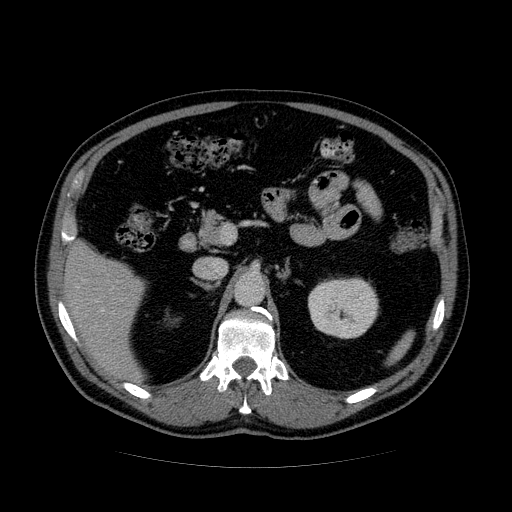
Picture 1: Venous-phase CT, axial slice, soft-tissue window (W 400, L 90).
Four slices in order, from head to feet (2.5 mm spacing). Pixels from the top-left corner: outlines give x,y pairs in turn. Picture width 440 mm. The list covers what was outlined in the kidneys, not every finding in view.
FINDINGS:
1. The picture shows the right kidney, outline (167,314,170,319,180,318,173,325,167,325,167,320,164,319).
2. The left kidney is seen (6.3 × 5.4 cm, averaging 145 HU); outline (358,277,370,282,379,300,379,308,373,324,355,338,342,339,321,332,313,325,307,299,316,285,334,278).
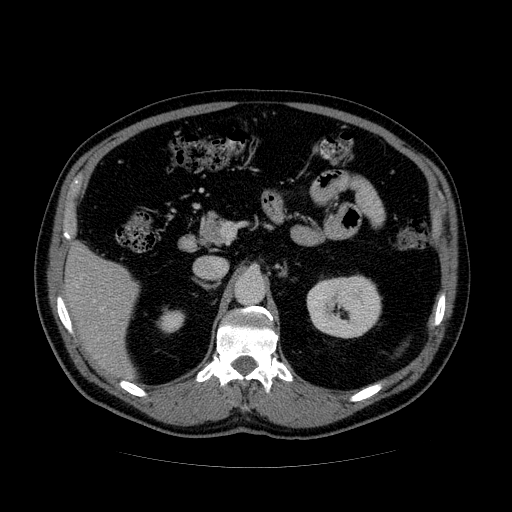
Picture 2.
FINDINGS:
1. The picture shows the right kidney, 2.6 cm in long axis, averaging 110 HU; outline (164,309,180,310,185,316,182,326,174,332,163,332,156,323).
2. The left kidney is seen (6.6 × 5.6 cm, about 140 HU); outline (353,275,370,278,380,295,381,310,376,324,358,337,341,338,321,332,312,325,306,297,319,280).
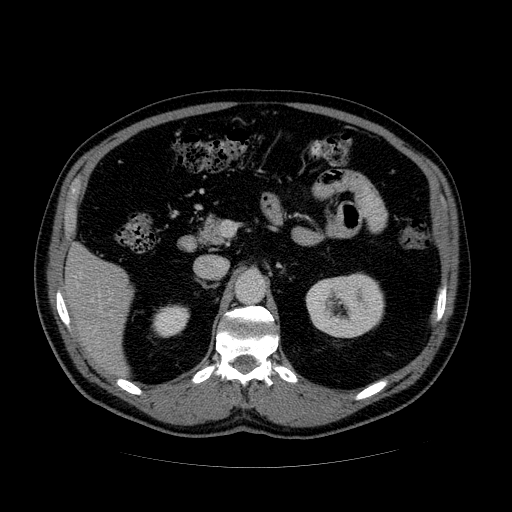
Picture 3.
FINDINGS:
1. The right kidney is seen (3.6 × 2.8 cm, mean 140 HU); outline (169,305,178,305,188,308,189,314,188,320,181,332,167,337,161,337,155,333,152,327,155,312,161,307).
2. Left kidney: 6.9 cm in long axis, averaging 135 HU; outline (358,272,378,283,384,301,383,312,379,323,368,331,353,338,341,338,323,332,312,324,306,307,306,293,319,280).
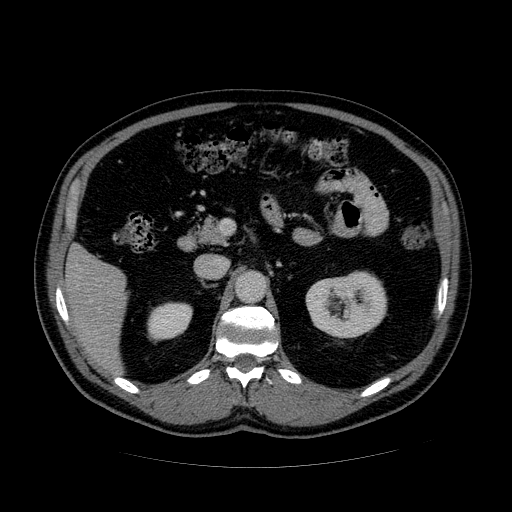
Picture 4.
FINDINGS:
1. Right kidney: 4.7 cm in long axis, about 145 HU; outline (168,301,184,302,192,306,193,311,188,326,181,334,171,339,155,342,148,339,146,324,152,307).
2. Left kidney: 7.2 × 6.0 cm; outline (353,271,373,273,382,281,387,298,386,315,379,325,352,338,335,337,313,325,306,307,306,293,313,283,324,278,346,276).